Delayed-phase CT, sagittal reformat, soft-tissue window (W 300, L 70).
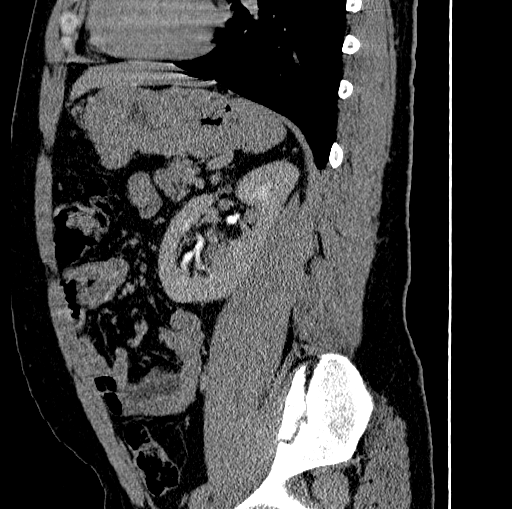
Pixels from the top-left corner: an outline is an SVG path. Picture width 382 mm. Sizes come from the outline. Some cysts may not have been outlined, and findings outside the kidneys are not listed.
[{"finding": "left kidney", "details": "about 80 HU", "outline": "M283 159L298 168L299 175L297 182L260 246L237 238L241 232L238 223L227 224L223 221L217 224L214 228H210L209 224H202L199 232L204 234L206 240L201 254L203 262L201 267L207 275L204 288L208 297L212 300L203 302H178L171 300L161 284L158 273L160 244L171 219L183 205L204 193L234 189L246 173L270 162Z"}, {"finding": "edge of the mass in the left kidney", "details": "54 mm in long axis", "outline": "M209 229L223 234L226 239H242L259 247L243 282L234 291L216 299L207 295L205 286L208 274L202 266V250L207 243L205 233Z"}]